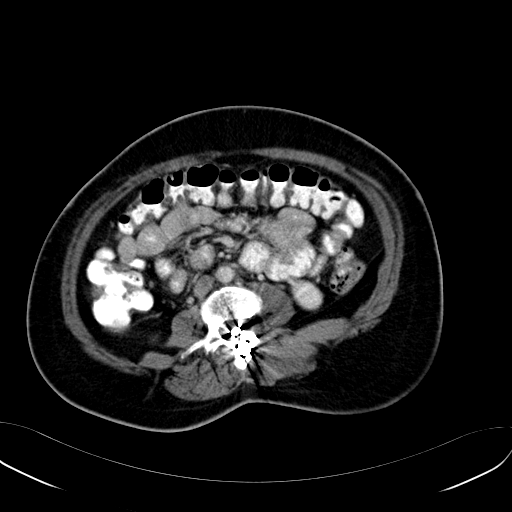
Picture 1: Axial slice of a contrast-enhanced CT (venous phase), soft-tissue window.
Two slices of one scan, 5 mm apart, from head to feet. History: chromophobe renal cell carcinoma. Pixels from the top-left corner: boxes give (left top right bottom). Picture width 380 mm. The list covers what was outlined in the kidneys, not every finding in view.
- Left kidney: 2.8 × 1.9 cm; box (291 280 322 309)
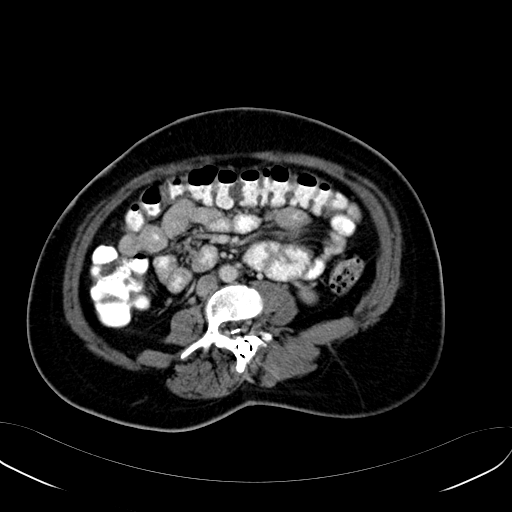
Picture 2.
- Left kidney: 1.5 cm in long axis; box (299 287 316 303)